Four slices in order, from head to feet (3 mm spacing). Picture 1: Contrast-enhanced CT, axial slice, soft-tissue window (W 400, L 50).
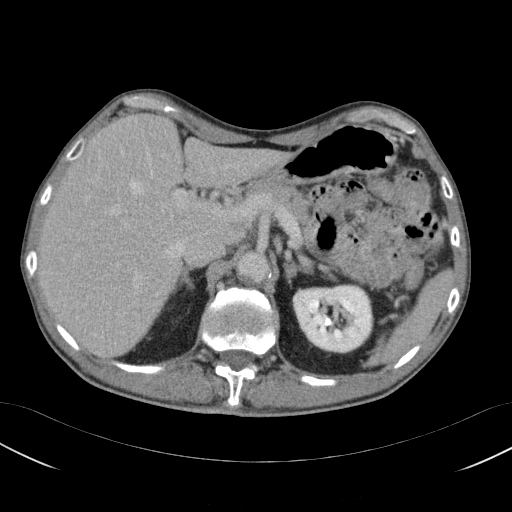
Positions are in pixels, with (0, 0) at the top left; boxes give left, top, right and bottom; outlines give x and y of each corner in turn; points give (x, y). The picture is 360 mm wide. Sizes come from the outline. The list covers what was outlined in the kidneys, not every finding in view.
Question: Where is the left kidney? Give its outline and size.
Answer: <outline>355 285 362 288 370 300 373 319 369 336 361 346 342 353 326 351 312 345 301 330 294 313 292 299 296 291 312 287</outline>, 61 × 51 mm.
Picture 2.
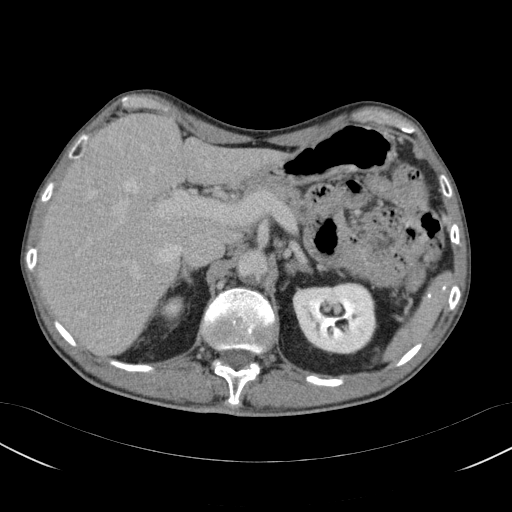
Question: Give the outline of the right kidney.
Answer: <outline>173 296 180 296 183 305 181 313 175 321 168 321 160 315 160 308 168 299</outline>, 20 × 15 mm, averaging 75 HU.
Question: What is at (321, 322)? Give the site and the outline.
Answer: Left kidney, 63 mm in long axis, about 165 HU; <outline>343 283 362 285 370 292 374 304 375 329 370 340 364 347 351 353 329 352 312 345 301 330 295 315 292 299 295 291 310 287 332 287</outline>.
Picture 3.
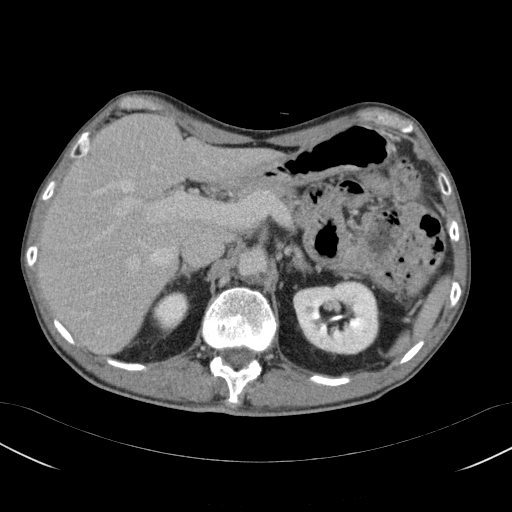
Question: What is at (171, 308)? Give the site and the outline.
Answer: Right kidney, 31 mm in long axis, about 135 HU; <outline>175 291 186 294 188 301 186 315 172 330 162 331 152 318 152 309 164 294</outline>.
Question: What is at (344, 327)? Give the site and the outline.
Answer: Left kidney, 66 mm in long axis, averaging 150 HU; <outline>341 282 356 282 365 285 372 292 377 304 379 326 377 336 364 350 352 354 333 353 312 345 305 338 296 318 293 306 295 292 310 287 332 287</outline>.
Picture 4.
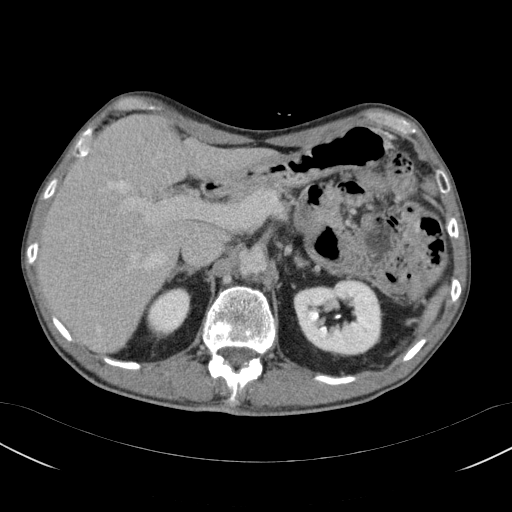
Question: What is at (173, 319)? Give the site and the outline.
Answer: Right kidney, 39 mm in long axis, averaging 145 HU; <outline>175 288 185 289 190 297 189 310 186 318 177 329 169 334 157 335 151 333 146 320 147 310 150 304 157 295 166 290</outline>.
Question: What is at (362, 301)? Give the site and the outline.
Answer: Left kidney (part 1 of 2), 68 × 55 mm, mean 150 HU; <outline>345 279 364 283 373 291 379 302 379 340 365 352 350 355 316 347 306 339 296 317 293 304 295 293 311 287 333 287</outline>.
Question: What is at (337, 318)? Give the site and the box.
Answer: Left kidney (part 2 of 2), 6 × 5 mm; <box>334 312 341 319</box>.